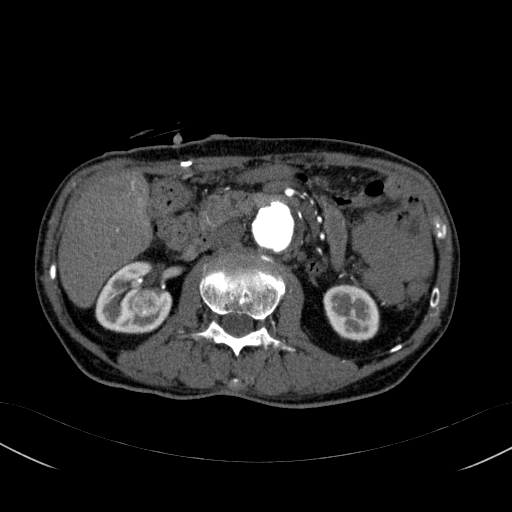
Picture 1: Arterial-phase CT, axial slice, soft-tissue window, mean of 3 thin slices.
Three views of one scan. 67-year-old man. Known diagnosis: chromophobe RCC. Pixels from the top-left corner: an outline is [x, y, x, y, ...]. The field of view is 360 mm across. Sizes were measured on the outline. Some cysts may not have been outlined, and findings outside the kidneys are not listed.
- Right kidney: outline [149, 262, 157, 275, 154, 285, 158, 286, 162, 282, 171, 295, 169, 313, 155, 329, 147, 332, 125, 333, 103, 327, 97, 320, 95, 310, 104, 285, 112, 274, 129, 263]
- Region outlined for the mass in the right kidney: outline [143, 289, 154, 289, 160, 292, 161, 304, 157, 314, 145, 317, 135, 316, 130, 306, 130, 301, 133, 293]
- Left kidney: 4.7 × 3.6 cm; outline [339, 285, 354, 286, 365, 290, 379, 311, 379, 328, 377, 333, 364, 340, 340, 337, 326, 317, 323, 304, 324, 292]
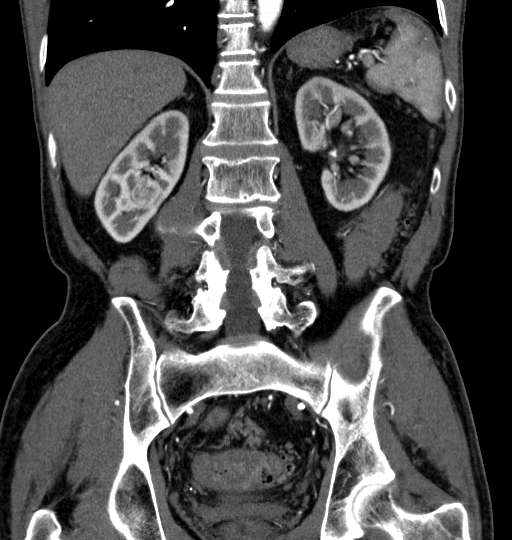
Picture 2: Coronal reformat of an arterial-phase CT, soft-tissue window.
- Right kidney: outline [167, 110, 180, 111, 187, 116, 189, 125, 186, 158, 181, 173, 170, 193, 139, 234, 127, 242, 118, 242, 104, 228, 95, 210, 94, 199, 99, 182, 119, 152, 149, 120]
- Region outlined for the mass in the right kidney: outline [144, 175, 157, 180, 160, 185, 161, 191, 157, 203, 148, 206, 139, 206, 133, 204, 129, 194, 134, 181]
- Left kidney: 9.8 × 5.9 cm; outline [312, 77, 330, 79, 362, 96, 383, 122, 388, 135, 390, 158, 384, 177, 366, 204, 351, 210, 333, 207, 326, 198, 321, 182, 322, 169, 328, 165, 327, 150, 341, 144, 346, 147, 357, 143, 356, 130, 349, 139, 340, 131, 341, 124, 350, 116, 342, 115, 338, 125, 328, 134, 331, 145, 322, 150, 304, 149, 296, 126, 296, 93]
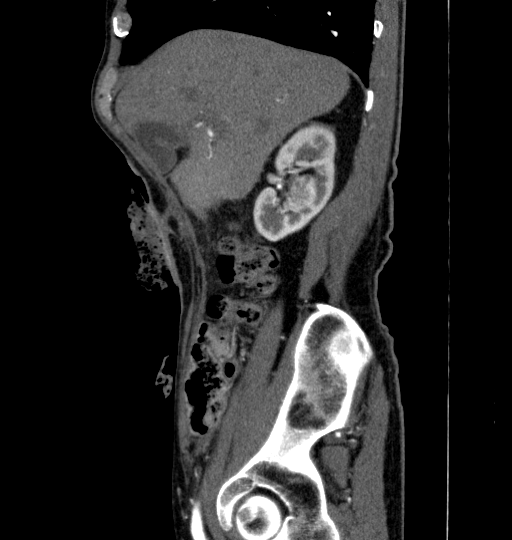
Picture 3: Contrast-enhanced CT (arterial phase), sagittal reformat, soft-tissue window.
- Right kidney: outline [319, 123, 330, 127, 335, 137, 334, 184, 329, 199, 313, 218, 299, 230, 275, 241, 263, 237, 255, 226, 253, 210, 255, 200, 260, 191, 264, 187, 273, 185, 271, 182, 275, 173, 274, 162, 279, 147, 291, 135, 310, 124]
- Region outlined for the mass in the right kidney: outline [308, 175, 313, 178, 317, 185, 317, 195, 313, 203, 310, 205, 299, 206, 291, 201, 289, 194, 289, 184, 292, 179]